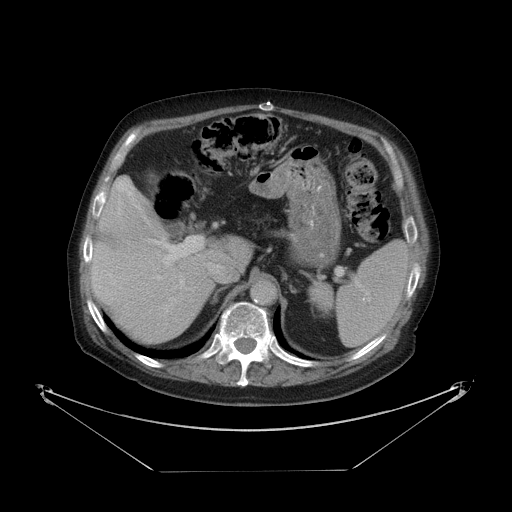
Picture 1: Contrast-enhanced CT (venous phase), axial slice, soft-tissue window (W 400, L 50).
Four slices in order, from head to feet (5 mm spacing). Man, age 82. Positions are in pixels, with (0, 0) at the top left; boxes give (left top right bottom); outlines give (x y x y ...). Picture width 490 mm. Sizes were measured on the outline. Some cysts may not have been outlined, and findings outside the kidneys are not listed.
[{"finding": "outer part of the mass in the upper pole of the left kidney", "details": "10 mm in long axis", "box": "(323 310 332 315)"}]
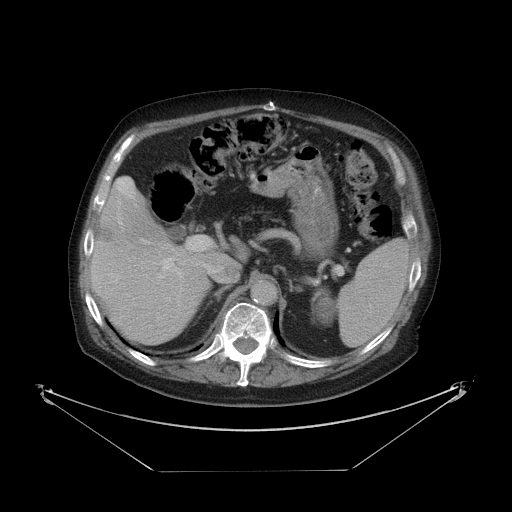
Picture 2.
[{"finding": "mass in the upper pole of the left kidney", "details": "32 mm in long axis, mean 20 HU", "outline": "(321 294 333 297 335 301 335 306 338 310 337 317 332 321 331 325 329 326 325 326 318 321 316 323 313 323 311 320 312 303 316 296)"}]
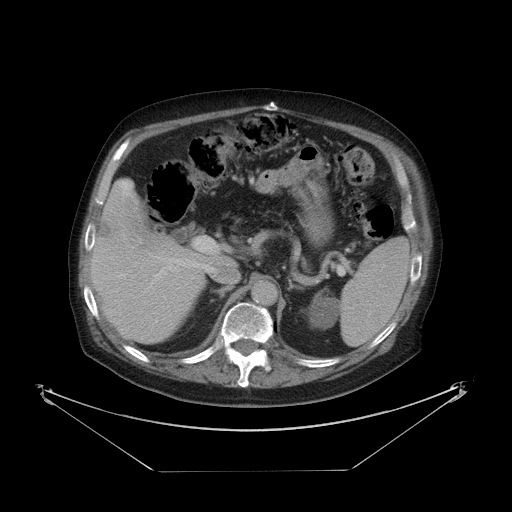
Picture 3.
[{"finding": "mass in the upper pole of the left kidney", "details": "38 mm in long axis, averaging 25 HU", "outline": "(317 294 335 297 338 299 338 318 331 327 322 329 310 327 306 314 302 311 309 306 314 296)"}]
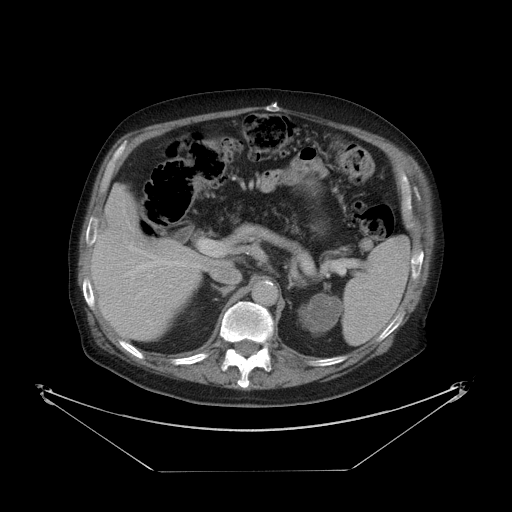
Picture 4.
[{"finding": "mass in the upper pole of the left kidney", "details": "46 mm in long axis, about 25 HU", "outline": "(321 292 336 296 342 302 342 314 330 329 320 335 312 335 299 321 299 307 308 302 312 296)"}]
Tissue diagnosis of the mass in the upper pole of the left kidney: papillary RCC.